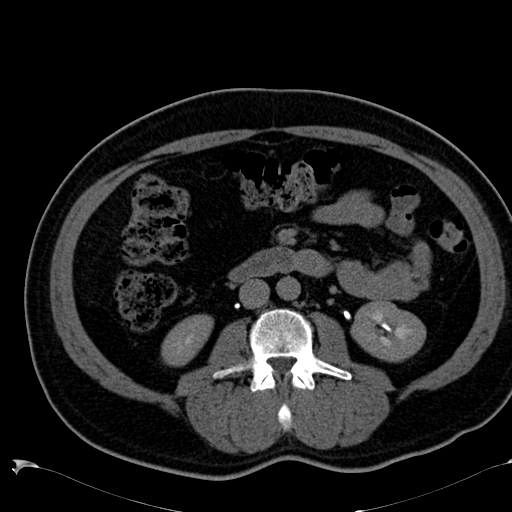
Picture 1: Delayed-phase CT, axial slice, soft-tissue window (W 450, L 110).
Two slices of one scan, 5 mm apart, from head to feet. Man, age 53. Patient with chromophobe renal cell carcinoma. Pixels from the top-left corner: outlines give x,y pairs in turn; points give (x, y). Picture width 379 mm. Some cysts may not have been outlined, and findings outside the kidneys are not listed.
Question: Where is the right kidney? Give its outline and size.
Answer: Outline (195,314,206,314,213,317,213,327,194,358,181,366,171,366,163,363,161,344,167,332,177,322), 5.0 cm in long axis, about 80 HU.
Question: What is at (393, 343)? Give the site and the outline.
Answer: Left kidney, 5.7 × 4.4 cm, averaging 85 HU; outline (375,300,391,302,397,308,414,314,424,324,426,336,423,344,414,355,398,362,385,361,371,355,360,347,351,334,351,326,357,310,362,305).
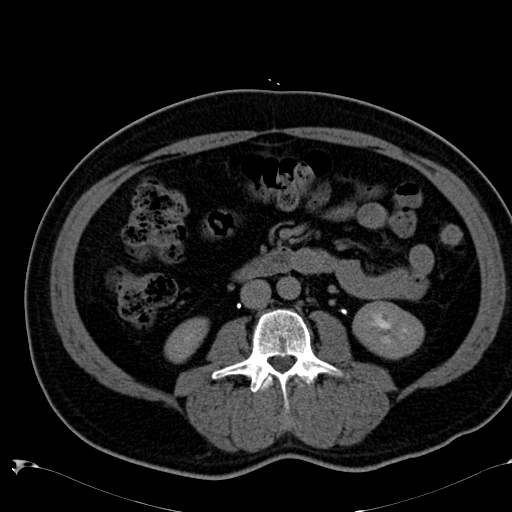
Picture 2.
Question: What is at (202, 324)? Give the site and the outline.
Answer: Right kidney, 4.2 × 2.4 cm, mean 80 HU; outline (196,317,208,319,208,330,195,353,178,363,172,362,165,357,164,345,178,324).
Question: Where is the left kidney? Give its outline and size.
Answer: Outline (373,301,390,302,415,316,423,325,423,340,408,355,396,359,380,356,369,351,354,333,353,321,356,312), 5.5 cm in long axis, mean 90 HU.